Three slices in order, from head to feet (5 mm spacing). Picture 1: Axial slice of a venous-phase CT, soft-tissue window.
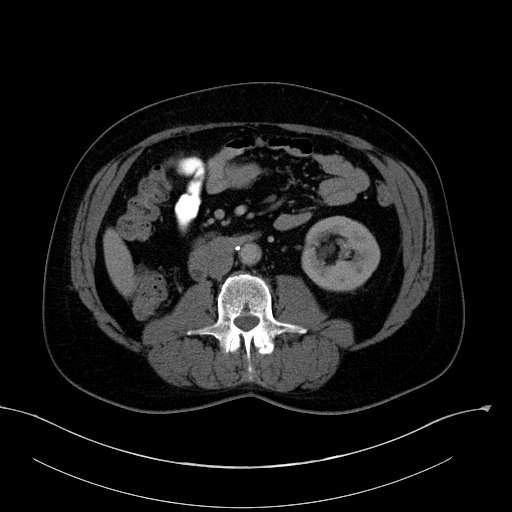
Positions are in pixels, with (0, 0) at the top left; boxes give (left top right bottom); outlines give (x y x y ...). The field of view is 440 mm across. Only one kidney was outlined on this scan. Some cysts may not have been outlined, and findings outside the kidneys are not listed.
[{"finding": "left kidney", "details": "69 × 66 mm", "outline": "(345 216 362 224 373 236 380 251 379 262 370 276 350 291 327 290 315 284 302 268 301 257 307 232 314 223 327 217)"}, {"finding": "edge of the left renal mass", "details": "5 × 4 mm", "box": "(356 267 361 272)"}]
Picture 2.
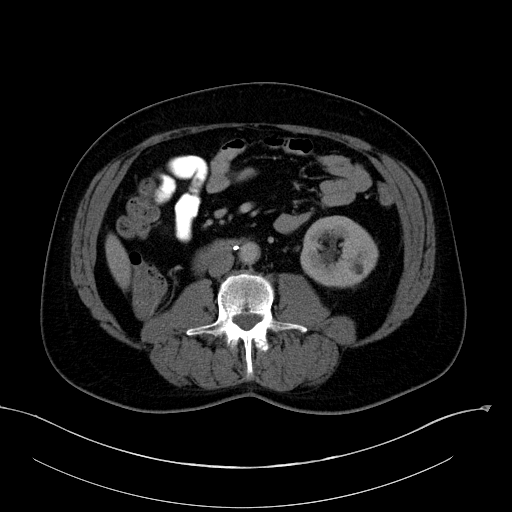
[{"finding": "left kidney", "details": "68 × 63 mm", "outline": "(346 216 359 224 373 239 378 251 376 263 358 284 342 288 326 286 310 277 302 268 300 255 306 231 320 218)"}, {"finding": "left renal mass", "details": "12 × 11 mm", "outline": "(354 262 359 262 363 265 363 270 360 274 356 274 350 269)"}]
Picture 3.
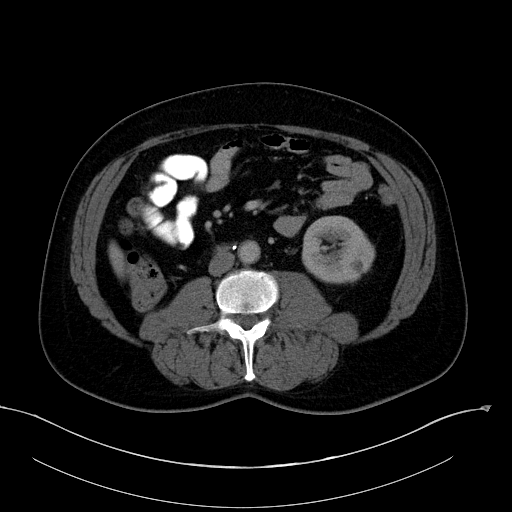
[{"finding": "left kidney", "details": "64 × 58 mm", "outline": "(323 216 345 216 364 231 373 244 374 256 370 268 353 282 325 282 306 270 302 261 306 230)"}, {"finding": "left renal mass", "details": "11 mm in long axis", "box": "(351 260 362 271)"}]